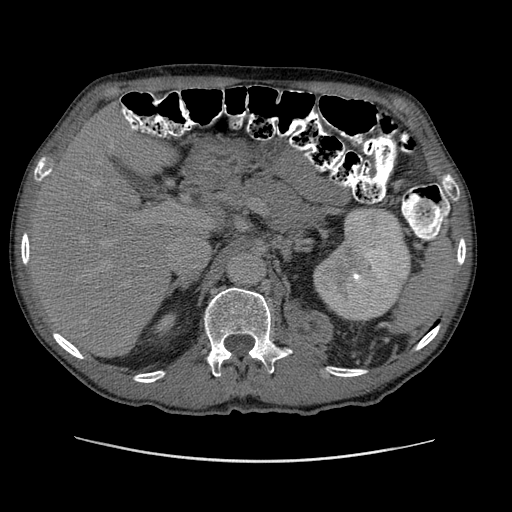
Picture 1: Axial slice of a contrast-enhanced CT (delayed phase), soft-tissue window (W 450, L 110).
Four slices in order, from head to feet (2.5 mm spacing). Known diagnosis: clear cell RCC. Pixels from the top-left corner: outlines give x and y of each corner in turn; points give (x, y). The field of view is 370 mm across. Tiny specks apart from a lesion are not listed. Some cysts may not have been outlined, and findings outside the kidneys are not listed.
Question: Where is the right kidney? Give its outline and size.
Answer: <outline>168 312 175 313 175 319 173 326 164 333 161 334 156 332 155 326 163 314</outline>, 1.9 cm in long axis.
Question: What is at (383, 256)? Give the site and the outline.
Answer: Left kidney, 8.4 × 6.3 cm; <outline>356 208 384 209 398 218 410 256 409 273 392 305 379 316 367 319 340 316 323 302 313 283 314 267 340 241 344 231 342 222 349 211</outline>.
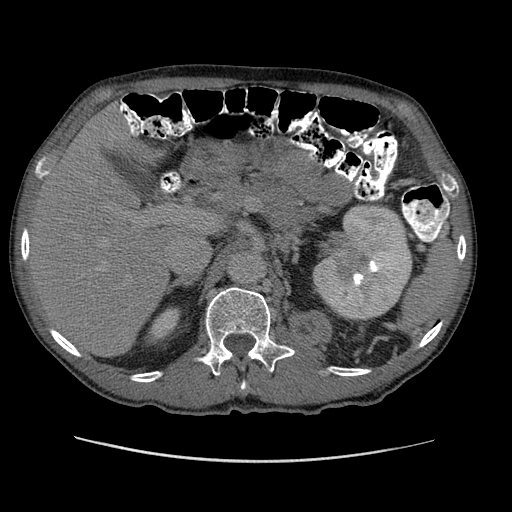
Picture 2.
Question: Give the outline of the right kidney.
Answer: <outline>168 307 176 307 180 309 179 322 167 336 161 338 153 338 149 336 148 332 149 327 157 315</outline>, 2.9 cm in long axis.
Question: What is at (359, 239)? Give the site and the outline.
Answer: Left kidney, 8.6 × 6.7 cm; <outline>357 204 375 204 394 211 401 218 411 254 411 270 398 300 390 309 378 316 349 318 341 316 324 301 315 289 312 271 328 243 331 233 341 229 341 220 344 213</outline>.
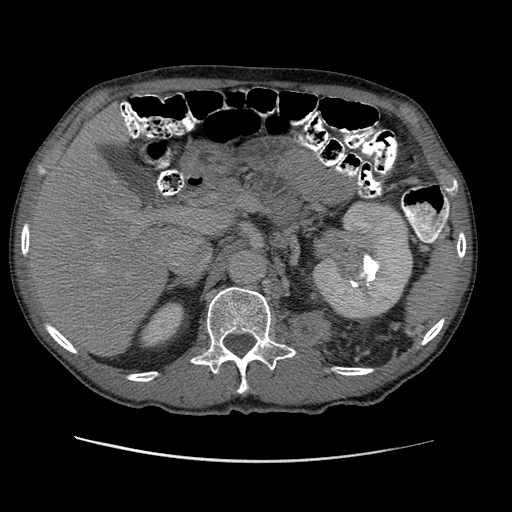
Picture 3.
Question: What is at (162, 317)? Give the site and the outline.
Answer: Right kidney, 4.3 cm in long axis; <outline>167 302 181 302 184 307 184 317 173 337 154 347 140 346 138 335 152 313</outline>.
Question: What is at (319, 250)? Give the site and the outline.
Answer: Edge of the tumor in the left kidney, 1.2 × 0.8 cm; <outline>323 237 326 240 326 245 318 253 315 250 314 245</outline>.
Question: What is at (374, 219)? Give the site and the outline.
Answer: Left kidney, 8.7 × 6.8 cm; <outline>356 201 376 201 392 205 401 213 408 228 412 256 411 274 399 300 385 311 365 317 346 316 326 302 313 280 313 267 327 245 325 231 330 227 340 227 341 214</outline>.
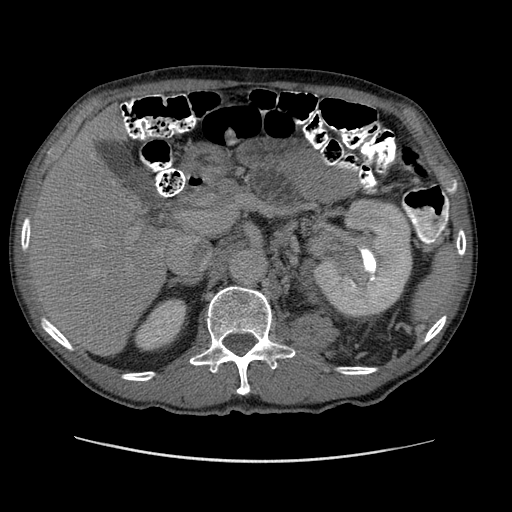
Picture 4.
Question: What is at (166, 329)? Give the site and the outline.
Answer: Right kidney, 4.8 × 2.6 cm; <outline>170 298 184 300 186 305 185 319 179 333 171 343 147 351 136 347 134 340 136 330 159 302</outline>.
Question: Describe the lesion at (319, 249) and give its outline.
Answer: Outer part of the tumor in the left kidney, 1.8 × 1.2 cm; <outline>321 233 326 237 326 245 322 253 315 256 308 250 308 243 310 239</outline>.
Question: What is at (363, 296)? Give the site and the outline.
Answer: Left kidney, 8.7 cm in long axis; <outline>356 199 380 199 396 205 409 224 411 270 401 295 390 307 355 316 331 305 315 282 313 269 327 240 321 226 324 223 341 225 340 217 332 212 346 209</outline>.